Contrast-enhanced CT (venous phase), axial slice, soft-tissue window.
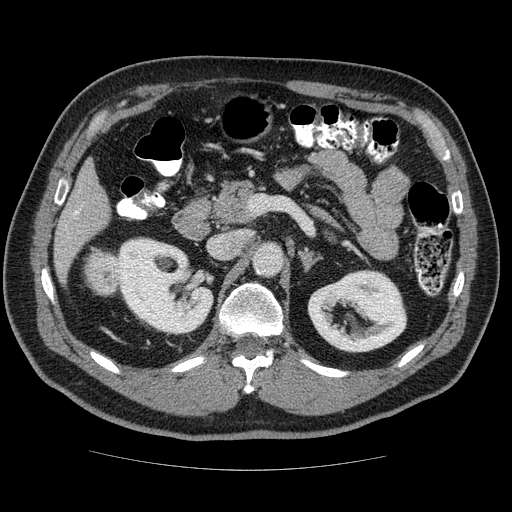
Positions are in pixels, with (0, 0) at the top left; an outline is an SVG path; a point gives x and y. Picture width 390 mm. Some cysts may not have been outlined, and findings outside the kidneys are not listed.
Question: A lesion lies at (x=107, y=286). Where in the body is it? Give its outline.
Answer: Outer part of the right renal mass, 3.9 cm in long axis; outline M95 248L113 252L121 261L123 269L122 277L117 291L112 295L104 296L96 294L85 284L83 258Z.
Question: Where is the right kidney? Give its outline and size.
Answer: Outline M147 237L183 251L187 257L190 275L200 286L210 289L213 297L211 307L200 326L185 333H167L151 327L129 309L118 290L124 269L117 254L122 242L131 238Z, 8.7 × 5.9 cm.
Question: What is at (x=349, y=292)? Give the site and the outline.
Answer: Left kidney, 7.7 × 6.4 cm; outline M353 272H380L398 287L406 313L403 332L393 341L369 351H346L329 344L319 335L308 314V301L312 292Z.